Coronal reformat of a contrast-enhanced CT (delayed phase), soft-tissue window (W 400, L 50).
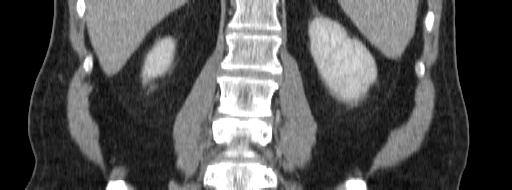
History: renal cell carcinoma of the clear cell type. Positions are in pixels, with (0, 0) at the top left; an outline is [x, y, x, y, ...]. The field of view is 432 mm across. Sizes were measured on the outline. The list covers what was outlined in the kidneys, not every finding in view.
| Finding | Details | Position |
|---|---|---|
| Right kidney | 4.8 × 2.4 cm | outline [171, 36, 175, 39, 176, 45, 170, 70, 157, 77, 150, 85, 143, 85, 140, 72, 146, 54, 157, 39] |
| Left kidney | 8.4 cm in long axis | outline [316, 15, 324, 15, 337, 21, 345, 27, 349, 34, 363, 42, 374, 59, 377, 79, 364, 99, 355, 106, 341, 103, 332, 97, 319, 76, 309, 49, 308, 22] |